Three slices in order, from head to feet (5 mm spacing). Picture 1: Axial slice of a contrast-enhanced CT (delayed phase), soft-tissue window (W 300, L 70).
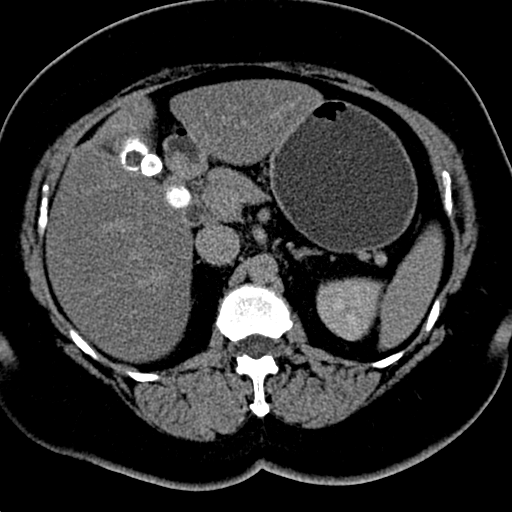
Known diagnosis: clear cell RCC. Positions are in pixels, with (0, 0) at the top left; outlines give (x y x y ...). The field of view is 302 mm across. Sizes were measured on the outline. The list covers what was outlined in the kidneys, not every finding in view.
The picture shows the left kidney, 4.3 × 4.0 cm, averaging 90 HU; outline (349 277 368 277 383 285 378 312 365 336 356 340 346 340 330 331 320 319 316 310 316 292 320 283).
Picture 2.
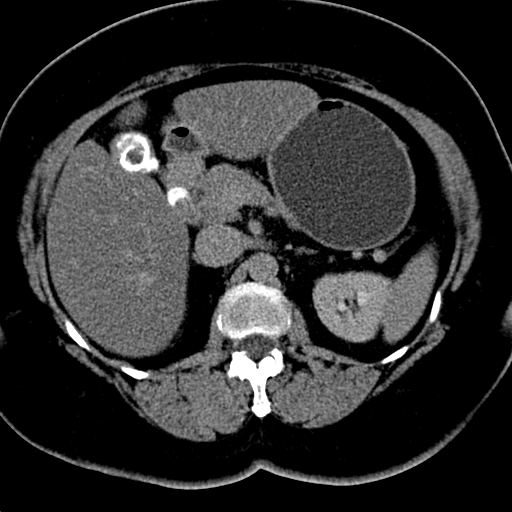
The left kidney is seen (4.8 × 4.8 cm, about 85 HU); outline (367 271 389 278 389 292 382 323 374 338 352 342 329 332 320 321 311 295 318 278 328 273).
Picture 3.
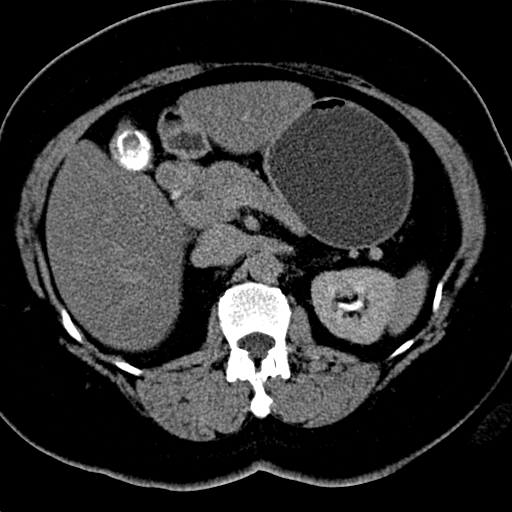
The left kidney is seen (5.3 × 4.7 cm, averaging 90 HU); outline (350 267 374 267 397 277 392 315 378 340 369 343 352 342 334 335 324 327 311 303 310 286 314 276 333 269 337 271).